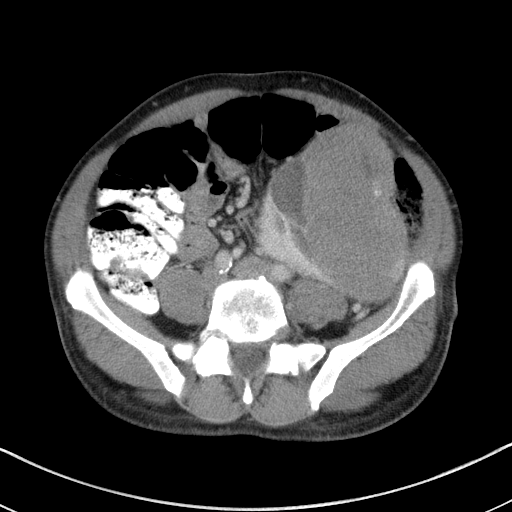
Picture 1: Contrast-enhanced CT (venous phase), axial slice, soft-tissue window.
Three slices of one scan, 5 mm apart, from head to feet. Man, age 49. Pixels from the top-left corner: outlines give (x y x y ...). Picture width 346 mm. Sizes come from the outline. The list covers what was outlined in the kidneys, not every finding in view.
Left kidney: outline (267 188 277 208 299 233 301 249 323 280 298 274 260 250 254 238 254 223). The picture shows a mass in the left kidney, 125 mm in long axis; outline (338 125 352 125 362 151 369 154 372 159 384 161 390 166 395 189 392 198 399 211 403 214 406 224 408 252 403 274 390 299 380 304 353 300 324 281 302 249 299 233 277 208 269 189 272 171 279 167 286 158 294 157 301 153 316 134).
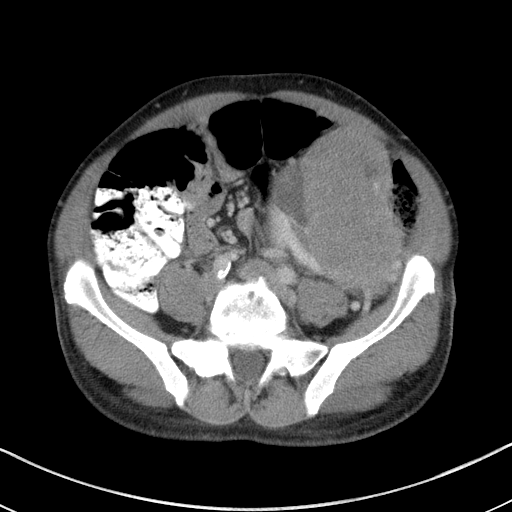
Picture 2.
The picture shows the left kidney, outline (272 201 295 226 316 272 287 253 269 252 264 223 266 207). Mass in the left kidney: 117 × 81 mm; outline (335 129 351 131 362 150 371 158 382 161 390 172 392 184 388 203 396 221 404 232 400 265 394 280 384 295 345 290 317 273 295 226 273 200 272 186 274 173 279 172 288 160 301 157 326 132).
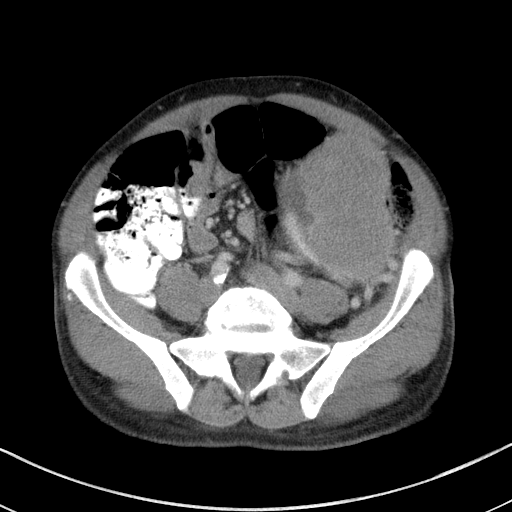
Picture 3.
The left kidney is seen; outline (284 214 291 217 298 232 300 234 305 249 309 253 309 256 303 254 294 242 286 239 282 223 282 218). A mass in the left kidney is seen (103 × 74 mm); outline (336 133 349 135 359 144 363 151 381 162 386 172 385 204 391 216 394 245 384 272 366 282 337 279 312 261 291 217 281 209 281 176 287 169 294 168 297 162 321 148 327 138).
The mass in the left kidney proved to be papillary renal cell carcinoma.